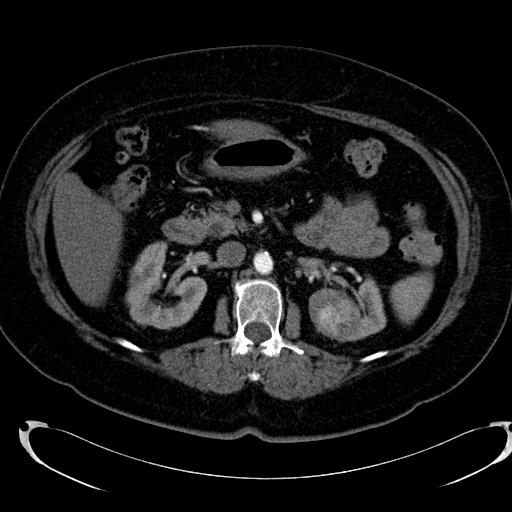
Picture 1: Arterial-phase CT, axial slice, soft-tissue window (W 400, L 90).
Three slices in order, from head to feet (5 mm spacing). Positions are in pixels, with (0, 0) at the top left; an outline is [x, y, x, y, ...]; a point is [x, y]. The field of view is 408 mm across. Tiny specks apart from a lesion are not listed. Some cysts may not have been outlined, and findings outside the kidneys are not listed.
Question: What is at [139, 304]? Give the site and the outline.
Answer: Right kidney, 71 mm in long axis, about 80 HU; outline [158, 241, 167, 244, 163, 268, 167, 275, 161, 288, 151, 295, 152, 299, 171, 306, 180, 299, 178, 295, 164, 294, 168, 280, 180, 263, 197, 272, 187, 271, 181, 279, 197, 276, 206, 283, 206, 292, 198, 309, 185, 323, 176, 327, 159, 328, 138, 324, 132, 319, 125, 301, 130, 270, 138, 255, 148, 245].
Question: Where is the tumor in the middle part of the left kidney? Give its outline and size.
Answer: Outline [334, 295, 346, 296, 352, 299, 359, 309, 359, 324, 357, 329, 343, 341, 330, 338, 318, 331, 311, 317, 311, 308, 319, 307], 41 mm in long axis, mean 80 HU.
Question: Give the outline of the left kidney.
Answer: Outline [369, 276, 375, 281, 386, 318, 385, 326, 363, 338, 344, 341, 355, 333, 360, 324, 360, 309, 353, 299, 346, 295, 334, 294, 318, 307, 311, 308, 310, 311, 310, 297, 326, 287, 340, 289, 348, 285, 357, 290, 360, 280], about 70 HU.
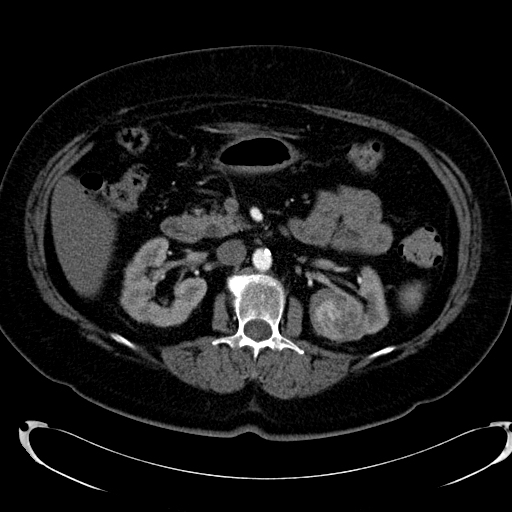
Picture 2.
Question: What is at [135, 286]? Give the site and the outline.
Answer: Right kidney, about 80 HU; outline [156, 237, 167, 239, 171, 253, 167, 260, 178, 260, 191, 266, 206, 284, 204, 295, 183, 322, 166, 327, 137, 321, 120, 303, 125, 267, 141, 245].
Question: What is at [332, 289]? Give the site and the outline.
Answer: Left kidney (part 1 of 2); outline [331, 284, 337, 285, 350, 295, 323, 290, 312, 296, 318, 290, 327, 288].
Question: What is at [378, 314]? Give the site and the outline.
Answer: Left kidney (part 2 of 2), mean 80 HU; outline [368, 266, 375, 270, 382, 285, 389, 318, 385, 327, 356, 339, 362, 327, 363, 310, 354, 296, 365, 307, 368, 301, 344, 281, 359, 288, 357, 277, 360, 269].
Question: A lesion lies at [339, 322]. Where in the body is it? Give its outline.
Answer: Tumor in the middle part of the left kidney, 48 mm in long axis, averaging 75 HU; outline [327, 291, 356, 298, 362, 310, 359, 334, 354, 339, 339, 342, 317, 334, 311, 319, 312, 296].
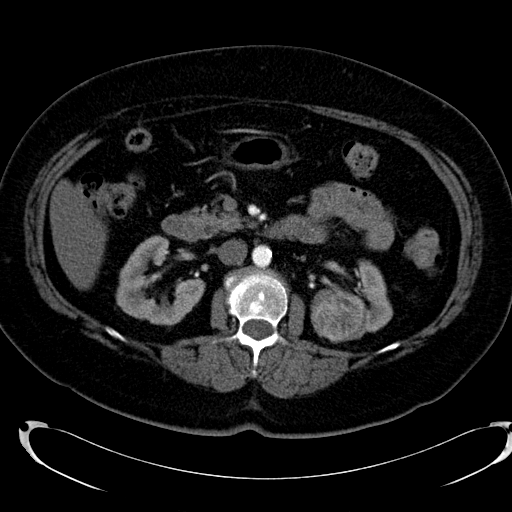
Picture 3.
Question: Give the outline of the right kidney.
Answer: Outline [154, 235, 167, 239, 167, 258, 161, 265, 149, 261, 144, 274, 150, 275, 171, 264, 161, 279, 145, 289, 147, 296, 153, 297, 158, 304, 161, 296, 166, 296, 170, 303, 174, 297, 176, 281, 179, 278, 193, 278, 191, 271, 204, 283, 198, 303, 180, 322, 172, 325, 159, 325, 136, 318, 122, 311, 116, 298, 121, 268, 138, 244], mean 80 HU.
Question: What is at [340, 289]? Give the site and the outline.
Answer: Left kidney (part 1 of 2); outline [330, 283, 334, 283, 346, 291, 334, 291, 326, 288].
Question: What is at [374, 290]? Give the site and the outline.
Answer: Left kidney (part 2 of 2), averaging 80 HU; outline [359, 260, 365, 260, 375, 265, 386, 287, 386, 296, 392, 312, 391, 318, 385, 326, 375, 331, 366, 332, 360, 336, 364, 325, 365, 308, 359, 296, 355, 295, 357, 293, 354, 288, 359, 280, 354, 270, 359, 266].
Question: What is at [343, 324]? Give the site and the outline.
Answer: Tumor in the middle part of the left kidney, 49 × 45 mm, mean 70 HU; outline [326, 289, 359, 296, 364, 308, 362, 331, 359, 338, 332, 342, 315, 332, 311, 318, 312, 301, 318, 291].
Tissue diagnosis of the tumor in the middle part of the left kidney: renal cell carcinoma of the clear cell type.